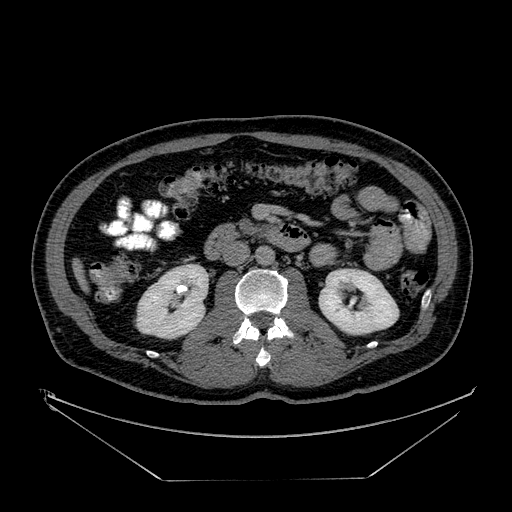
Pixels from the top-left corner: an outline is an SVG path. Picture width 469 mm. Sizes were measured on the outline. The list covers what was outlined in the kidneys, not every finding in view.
FINDINGS:
1. Right kidney: 8.4 cm in long axis; outline M195 264L205 268L209 279L208 291L203 302L205 314L196 327L172 339H164L138 332L135 326L138 301L147 287L166 271L179 265Z.
2. Left kidney: 7.7 cm in long axis; outline M351 268L367 271L375 276L397 305L399 315L395 323L390 327L365 335L354 336L341 332L324 317L319 307V292L328 274L336 269Z.
Axial slice of a contrast-enhanced CT, soft-tissue window.